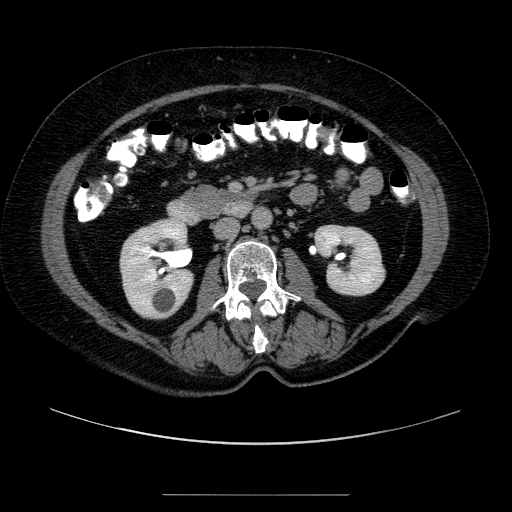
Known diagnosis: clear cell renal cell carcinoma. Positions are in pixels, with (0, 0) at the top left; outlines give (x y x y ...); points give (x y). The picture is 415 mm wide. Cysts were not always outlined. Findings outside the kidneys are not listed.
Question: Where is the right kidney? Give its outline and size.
Answer: Outline (173 218 184 222 187 229 191 259 187 267 193 275 191 289 185 302 173 315 160 319 145 318 131 309 122 288 119 270 121 247 135 230 159 219), 8.5 × 6.3 cm.
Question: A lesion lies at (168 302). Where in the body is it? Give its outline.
Answer: Right renal cyst, 2.1 cm in long axis, averaging 30 HU; outline (160 288 171 289 175 297 175 301 172 307 166 312 156 311 152 303 152 297 154 293).
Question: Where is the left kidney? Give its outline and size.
Answer: Outline (329 224 352 226 365 230 376 239 385 270 385 278 376 291 355 296 341 294 329 288 326 279 328 260 316 253 314 244 316 228), 7.0 × 5.3 cm.
Axial slice of a delayed-phase CT, soft-tissue window (W 400, L 90).